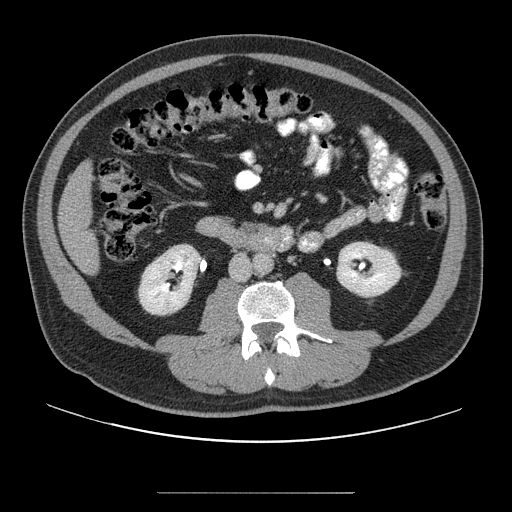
Picture 1: Contrast-enhanced CT, axial slice, soft-tissue window (W 400, L 40).
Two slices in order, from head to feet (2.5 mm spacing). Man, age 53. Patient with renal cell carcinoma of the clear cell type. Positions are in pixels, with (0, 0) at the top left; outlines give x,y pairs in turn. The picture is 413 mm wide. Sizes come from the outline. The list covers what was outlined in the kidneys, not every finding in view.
| Finding | Details | Position |
|---|---|---|
| Right kidney | 6.5 × 4.5 cm, mean 155 HU | outline (181,244,191,245,200,254,201,261,188,302,179,311,168,315,155,315,145,311,138,297,142,272,153,259,170,246) |
| Left kidney | 5.5 × 4.5 cm, mean 155 HU | outline (364,241,389,248,402,269,398,282,375,297,359,297,338,283,336,276,338,253,345,245) |
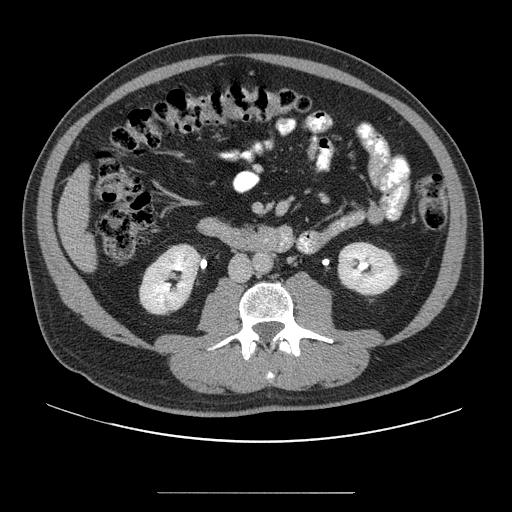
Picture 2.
| Finding | Details | Position |
|---|---|---|
| Right kidney | 6.5 × 4.1 cm, about 155 HU | outline (192,245,201,258,189,297,175,311,156,314,147,311,140,303,139,295,146,269,170,246) |
| Left kidney | 5.3 × 4.2 cm, mean 155 HU | outline (356,242,375,245,390,252,400,274,387,290,372,296,360,294,340,282,338,256,340,249) |